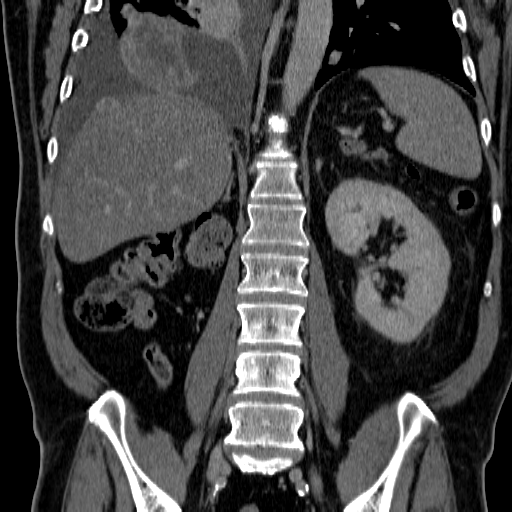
Contrast-enhanced CT (venous phase), coronal reformat, soft-tissue window (W 450, L 110).
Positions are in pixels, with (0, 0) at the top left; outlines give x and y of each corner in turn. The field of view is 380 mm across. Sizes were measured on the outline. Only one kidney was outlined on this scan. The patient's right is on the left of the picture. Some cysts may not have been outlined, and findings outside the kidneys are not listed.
[{"finding": "left kidney", "details": "averaging 110 HU", "outline": "<outline>348 178 364 178 367 181 384 183 409 197 418 209 434 223 449 253 451 265 444 300 437 315 417 338 405 344 391 341 373 330 358 315 354 300 358 281 357 267 361 259 369 254 377 259 389 252 394 243 399 245 405 238 402 236 401 227 395 227 392 221 382 219 375 236 367 240 367 250 356 258 334 247 327 231 325 206 329 194 341 181</outline>"}]